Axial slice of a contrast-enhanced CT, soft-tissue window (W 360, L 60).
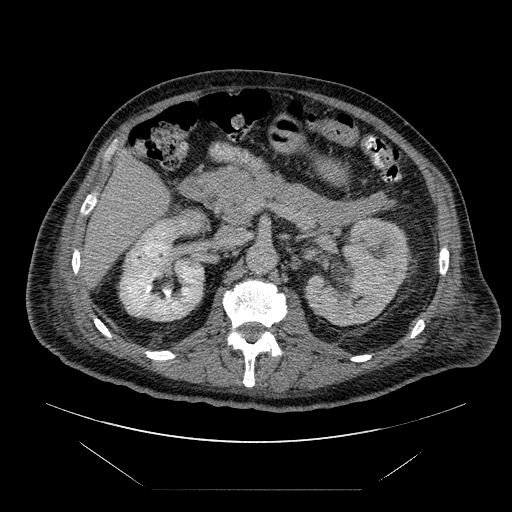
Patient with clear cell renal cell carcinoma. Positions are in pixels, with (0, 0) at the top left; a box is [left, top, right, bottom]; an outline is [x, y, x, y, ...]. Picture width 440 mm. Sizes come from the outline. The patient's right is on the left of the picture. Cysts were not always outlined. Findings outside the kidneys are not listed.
- Right kidney: 9.0 cm in long axis; outline [167, 218, 175, 235, 179, 237, 175, 239, 175, 244, 188, 244, 203, 266, 202, 299, 195, 309, 179, 319, 154, 321, 137, 318, 127, 314, 120, 302, 118, 285, 122, 264, 127, 251, 141, 233]
- Edge of the mass in the right kidney: 3.7 × 2.6 cm; outline [198, 208, 202, 210, 209, 220, 209, 229, 203, 235, 200, 234, 191, 237, 177, 236, 168, 221, 168, 218, 176, 214, 181, 210]
- Edge of the cyst in the left kidney: 1.0 × 0.6 cm; box [338, 281, 347, 290]
- Left kidney: 10.5 × 6.5 cm, averaging 90 HU; outline [367, 218, 379, 218, 395, 223, 403, 230, 407, 239, 408, 268, 406, 277, 384, 310, 368, 321, 352, 325, 335, 325, 315, 314, 305, 297, 307, 281, 313, 275, 321, 274, 333, 286, 346, 290, 347, 285, 335, 278, 333, 264, 338, 261, 346, 264, 341, 251, 354, 223]